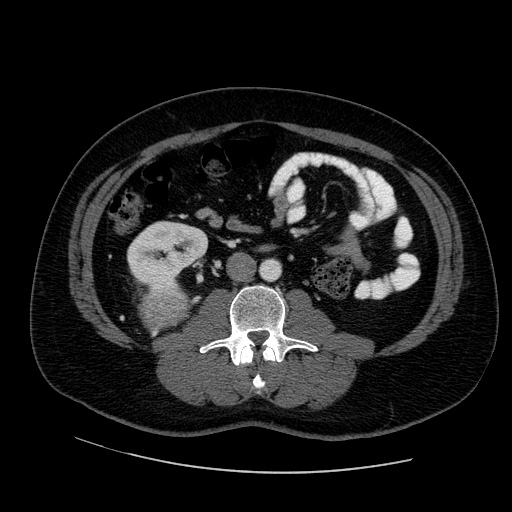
Picture 1: Contrast-enhanced CT, axial slice, soft-tissue window (W 450, L 110).
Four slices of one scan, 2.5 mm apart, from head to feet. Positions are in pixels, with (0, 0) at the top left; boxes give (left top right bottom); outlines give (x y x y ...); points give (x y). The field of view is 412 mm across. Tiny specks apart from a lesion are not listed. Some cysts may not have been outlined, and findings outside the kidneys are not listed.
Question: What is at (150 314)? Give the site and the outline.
Answer: Edge of the region outlined for the tumor in the right kidney; outline (164 287 184 289 188 296 188 316 185 321 158 332 147 332 138 316 137 307 142 296 154 289).
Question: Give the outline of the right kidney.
Answer: Outline (161 220 179 222 202 229 207 236 207 250 197 262 181 271 178 280 182 288 163 286 145 293 145 287 133 279 128 267 126 254 131 240 144 227), 69 × 57 mm, about 175 HU.
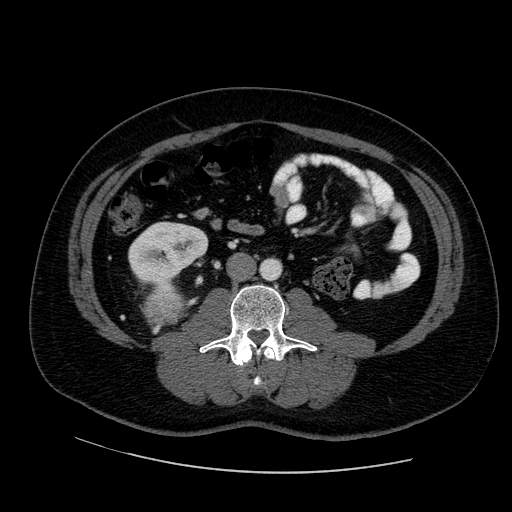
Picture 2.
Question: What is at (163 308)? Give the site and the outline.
Answer: Edge of the region outlined for the tumor in the right kidney; outline (157 290 172 290 183 296 183 316 173 324 150 326 146 322 141 309 144 298).
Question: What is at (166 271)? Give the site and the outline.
Answer: Right kidney, 68 × 60 mm, mean 175 HU; outline (160 221 198 227 208 239 206 253 184 268 173 281 178 293 171 289 158 289 150 293 151 286 135 278 128 260 131 242 146 227).
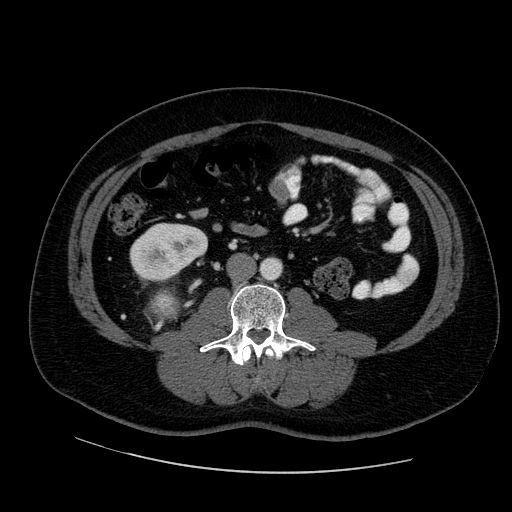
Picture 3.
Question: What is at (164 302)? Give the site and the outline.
Answer: Edge of the region outlined for the tumor in the right kidney; outline (159 292 168 292 178 298 179 306 175 319 167 321 149 319 145 317 144 309 151 295).
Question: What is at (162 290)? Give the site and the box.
Answer: Right kidney (part 1 of 2); box (158 289 169 292).
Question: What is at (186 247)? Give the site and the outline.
Answer: Right kidney (part 2 of 2), 66 × 46 mm, mean 180 HU; outline (158 223 178 223 198 227 207 237 207 249 167 281 159 282 141 279 134 273 129 256 131 244 149 227).
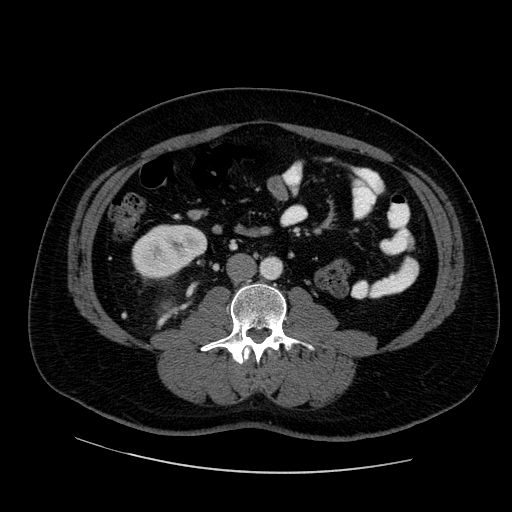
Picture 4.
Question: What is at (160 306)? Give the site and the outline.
Answer: Edge of the region outlined for the tumor in the right kidney; outline (164 299 171 299 171 308 158 315 156 309 159 301).
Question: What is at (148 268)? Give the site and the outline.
Answer: Right kidney, 64 mm in long axis, mean 180 HU; outline (161 224 188 225 197 227 205 235 207 246 204 253 169 277 160 280 142 277 132 265 133 244 152 227).